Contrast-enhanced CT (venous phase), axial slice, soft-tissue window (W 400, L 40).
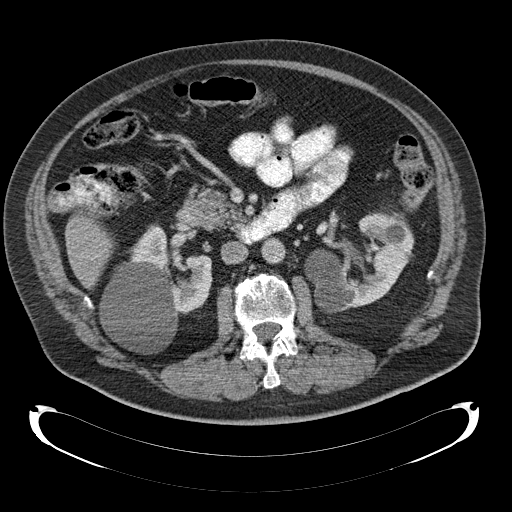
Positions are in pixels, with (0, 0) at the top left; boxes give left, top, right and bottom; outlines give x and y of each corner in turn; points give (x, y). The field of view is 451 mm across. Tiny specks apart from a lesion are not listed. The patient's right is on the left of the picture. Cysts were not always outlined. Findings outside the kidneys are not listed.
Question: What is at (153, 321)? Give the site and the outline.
Answer: Right renal cyst, 85 × 68 mm, mean 20 HU; <outline>123 262 151 262 161 268 171 284 177 325 171 341 157 352 145 354 121 346 107 335 101 324 101 297 114 269</outline>.
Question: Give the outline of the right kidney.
Answer: <outline>156 225 163 228 169 249 170 239 174 235 182 242 179 247 183 264 189 256 209 257 212 279 209 294 202 306 189 312 177 313 172 284 161 268 148 260 129 260 131 248 148 227</outline>.
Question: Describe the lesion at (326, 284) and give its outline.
Answer: Left renal cyst or adjoining cysts, 59 mm in long axis, mean 20 HU; <outline>314 250 329 251 336 255 350 288 354 292 352 301 340 311 324 312 315 302 316 286 305 271 307 258</outline>.
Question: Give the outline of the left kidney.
Answer: <outline>378 213 404 222 412 233 414 242 411 252 405 253 408 262 395 282 380 298 362 306 342 310 352 302 355 293 343 272 345 256 339 243 350 242 363 256 366 252 364 244 370 242 369 238 359 230 359 221 365 215</outline>.
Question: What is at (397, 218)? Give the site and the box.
Answer: Edge of the left renal mass (part 1 of 2), 23 × 3 mm; <box>380 213 404 221</box>.
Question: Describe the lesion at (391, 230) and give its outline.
Answer: Edge of the left renal mass (part 2 of 2), 19 × 19 mm; <outline>396 223 404 228 404 239 400 243 390 243 387 241 385 229</outline>.